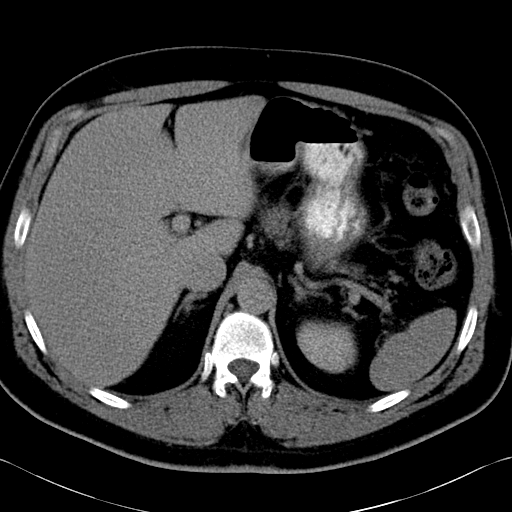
Delayed-phase CT, axial slice, soft-tissue window.
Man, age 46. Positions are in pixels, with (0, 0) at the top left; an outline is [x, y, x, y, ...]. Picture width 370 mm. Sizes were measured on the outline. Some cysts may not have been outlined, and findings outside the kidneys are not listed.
[{"finding": "left kidney", "details": "49 × 38 mm", "outline": "[319, 320, 350, 326, 357, 349, 354, 364, 343, 372, 331, 373, 309, 362, 297, 342, 296, 334, 301, 322]"}]